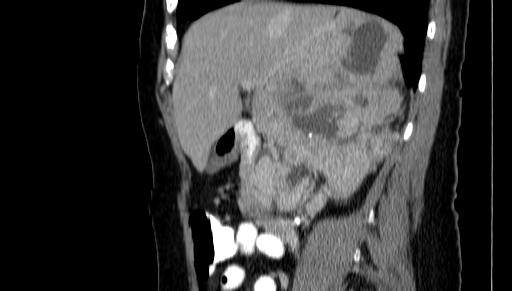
Sagittal reformat of a delayed-phase CT, soft-tissue window (W 400, L 90).
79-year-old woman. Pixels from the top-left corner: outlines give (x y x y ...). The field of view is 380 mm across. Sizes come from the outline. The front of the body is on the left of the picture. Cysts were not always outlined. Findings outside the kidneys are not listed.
[{"finding": "mass in the right kidney", "details": "138 × 107 mm, about 100 HU", "outline": "(339 14 365 18 382 30 386 37 385 48 397 63 395 84 401 96 396 112 387 118 396 140 388 154 379 163 371 165 357 189 345 199 331 197 328 186 319 172 303 165 283 163 280 153 259 130 252 113 255 95 263 88 276 67 289 59 302 40)"}]
Tissue diagnosis of the mass in the right kidney: clear cell RCC.